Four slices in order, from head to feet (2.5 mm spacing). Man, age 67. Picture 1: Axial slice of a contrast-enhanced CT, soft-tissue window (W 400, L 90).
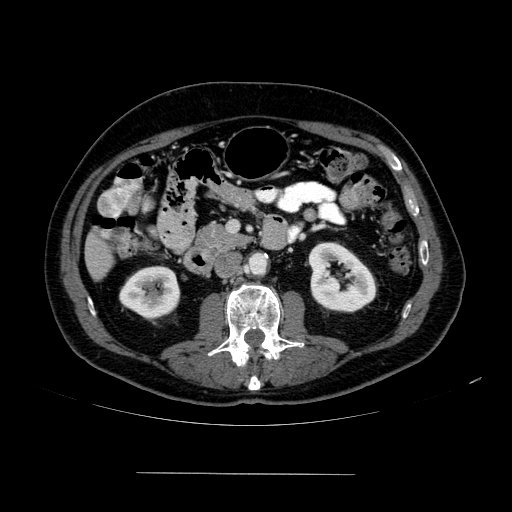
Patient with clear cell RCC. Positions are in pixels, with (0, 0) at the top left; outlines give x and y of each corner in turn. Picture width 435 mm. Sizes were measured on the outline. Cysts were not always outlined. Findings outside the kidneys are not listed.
- Right kidney: 53 × 44 mm; <outline>156 266 169 268 176 276 179 290 178 303 171 312 154 318 145 318 120 302 120 290 136 271</outline>
- Left kidney: 67 × 50 mm, mean 195 HU; <outline>322 243 335 243 353 253 372 275 375 293 372 301 351 312 329 309 319 304 313 297 311 289 313 271 309 255 313 247</outline>
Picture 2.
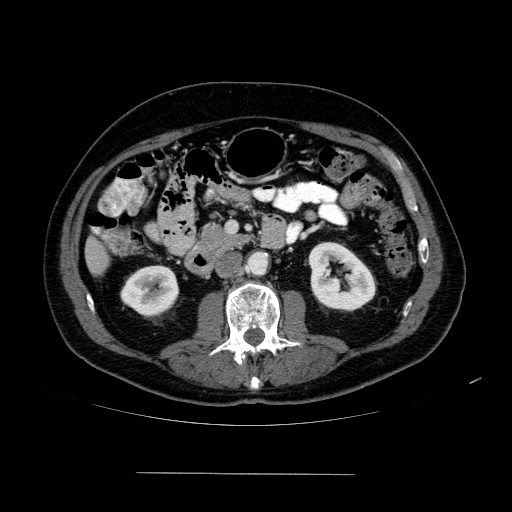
- Right kidney: 51 × 42 mm; <outline>150 266 169 268 175 275 178 290 176 300 169 309 147 316 123 302 120 292 132 274 140 268</outline>
- Left kidney: 66 × 49 mm, averaging 195 HU; <outline>332 242 342 245 354 253 372 275 375 288 372 299 352 310 337 309 321 303 314 295 311 285 312 270 309 256 315 245</outline>
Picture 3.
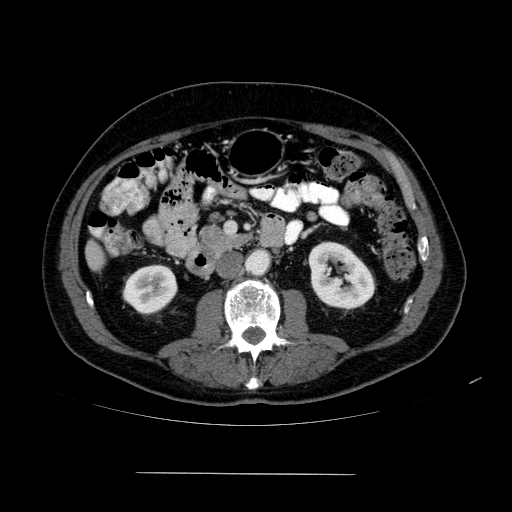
- Right kidney: 48 mm in long axis; <outline>153 265 169 268 175 277 176 293 161 310 142 313 125 302 123 290 126 280 133 272</outline>
- Left kidney: 65 × 48 mm; <outline>325 242 343 245 365 264 372 275 374 288 372 296 365 304 349 309 328 305 317 297 311 282 309 255 315 245</outline>
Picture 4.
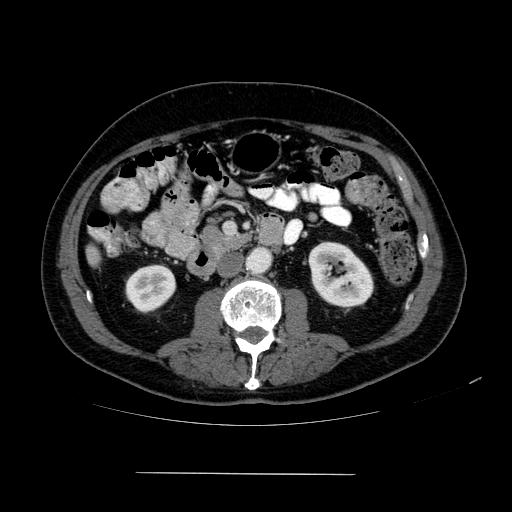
- Right kidney: 45 × 37 mm, about 190 HU; <outline>152 265 169 268 175 282 173 294 164 304 153 310 143 312 136 309 125 294 126 283 130 275 140 268</outline>
- Left kidney: 64 × 46 mm; <outline>325 242 344 245 365 264 372 279 372 292 365 302 342 306 331 304 321 297 313 285 309 254 314 246</outline>